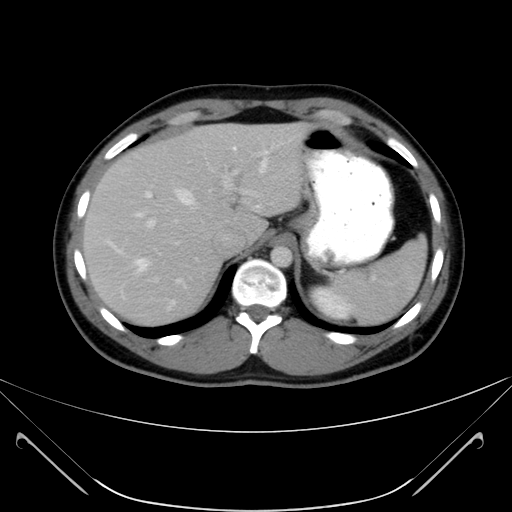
Picture 1: Axial slice of a contrast-enhanced CT (venous phase), soft-tissue window (W 360, L 60).
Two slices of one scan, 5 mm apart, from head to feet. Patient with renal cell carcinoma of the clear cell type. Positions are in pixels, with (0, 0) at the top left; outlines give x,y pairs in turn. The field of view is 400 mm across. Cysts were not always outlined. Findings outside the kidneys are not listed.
- Left kidney: 42 × 23 mm; outline (316,284,323,284,343,296,350,305,351,319,345,323,334,323,321,318,307,299,309,287)
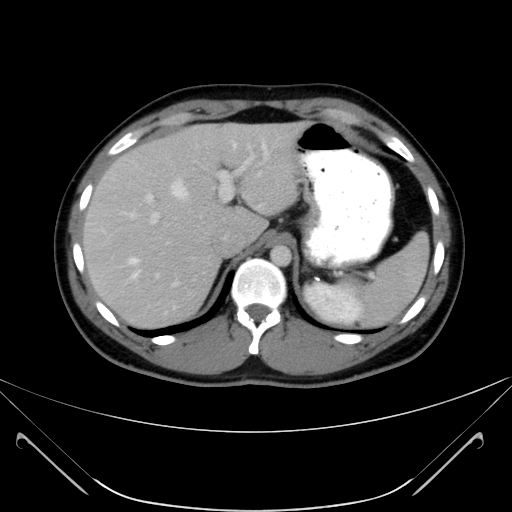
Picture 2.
- Left kidney: 52 × 34 mm; outline (315,278,348,286,362,303,359,319,346,327,318,320,301,299,304,282)